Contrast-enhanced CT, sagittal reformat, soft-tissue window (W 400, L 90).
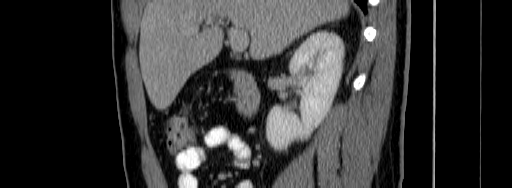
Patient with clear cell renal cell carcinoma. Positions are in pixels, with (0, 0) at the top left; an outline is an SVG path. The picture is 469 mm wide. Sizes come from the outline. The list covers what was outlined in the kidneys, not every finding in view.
- Right kidney: outline M325 30L336 33L343 41L345 55L340 83L327 116L308 140L294 141L286 149L279 152L275 151L266 138L265 124L269 110L274 104L285 102L284 85L289 75V60L300 43L312 33Z